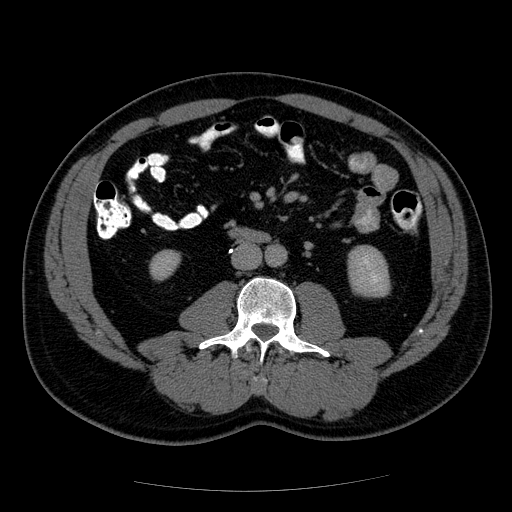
Picture 1: Axial slice of a contrast-enhanced CT (delayed phase), soft-tissue window.
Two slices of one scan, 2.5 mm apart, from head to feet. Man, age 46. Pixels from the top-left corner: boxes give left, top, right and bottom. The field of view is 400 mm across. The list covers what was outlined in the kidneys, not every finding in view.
[{"finding": "right kidney", "details": "3.0 × 2.1 cm", "box": "<box>149 250 180 281</box>"}, {"finding": "left kidney", "details": "4.6 × 3.6 cm", "box": "<box>347 245 391 298</box>"}]
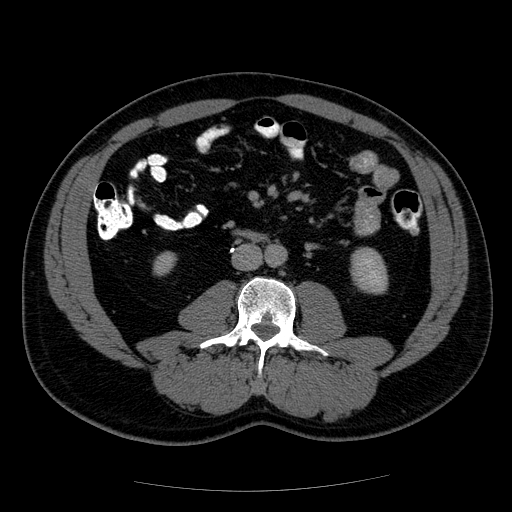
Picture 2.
[{"finding": "right kidney", "details": "2.4 × 1.7 cm", "box": "<box>153 251 177 276</box>"}, {"finding": "left kidney", "details": "4.2 cm in long axis", "box": "<box>349 247 388 295</box>"}]